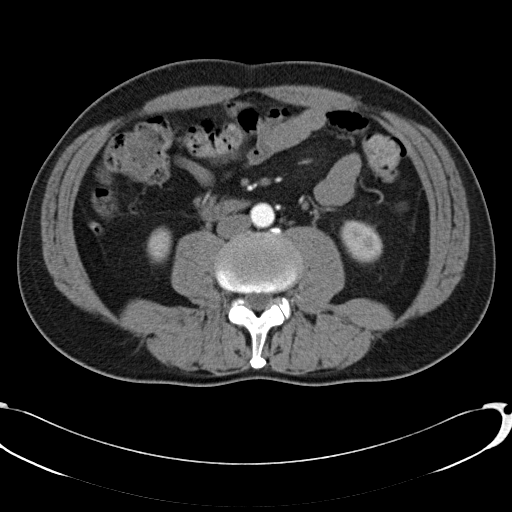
TECHNIQUE: Axial slice of a contrast-enhanced CT (arterial phase), soft-tissue window.
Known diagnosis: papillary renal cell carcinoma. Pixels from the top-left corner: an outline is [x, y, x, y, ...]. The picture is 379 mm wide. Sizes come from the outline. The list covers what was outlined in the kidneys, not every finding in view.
FINDINGS:
1. Right kidney: 28 × 18 mm; outline [164, 227, 170, 231, 171, 237, 169, 252, 164, 261, 153, 262, 148, 255, 147, 242, 154, 229].
2. Left kidney: 37 × 27 mm; outline [349, 220, 359, 221, 375, 228, 382, 243, 382, 251, 378, 258, 371, 262, 362, 262, 351, 257, 345, 249, 339, 234, 340, 228, 344, 221].